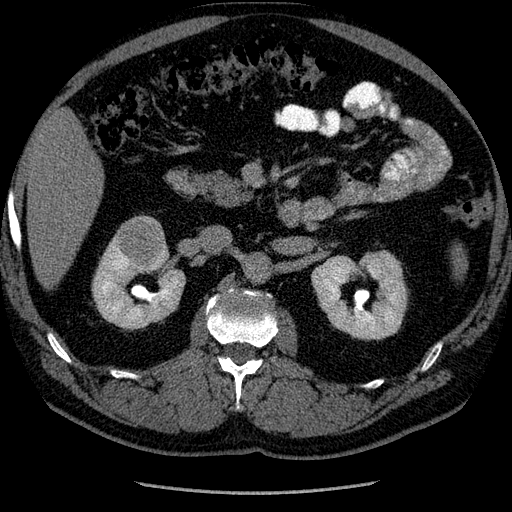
Picture 1: Axial slice of a contrast-enhanced CT (delayed phase), soft-tissue window (W 450, L 110).
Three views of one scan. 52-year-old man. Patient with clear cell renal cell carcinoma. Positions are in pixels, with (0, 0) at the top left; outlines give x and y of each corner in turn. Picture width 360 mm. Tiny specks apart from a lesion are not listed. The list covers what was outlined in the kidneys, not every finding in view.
Right kidney (part 1 of 2): <outline>115 234 118 251 133 270 144 272 157 267 169 251 177 258 176 267 186 277 177 309 163 321 151 323 143 329 127 331 107 322 99 314 93 300 93 275 100 256</outline>. The picture shows the right kidney (part 2 of 2), <outline>138 215 148 215 155 218 157 221 153 218 147 217 146 215</outline>. A right renal mass is seen (40 × 35 mm); <outline>134 216 145 216 153 219 162 228 167 253 162 262 153 269 134 270 117 249 115 238 117 229</outline>. The left kidney is seen (75 × 66 mm); <outline>387 251 399 260 407 290 406 308 398 331 382 339 364 340 336 329 318 304 311 285 312 270 327 258 336 255 346 255 356 261 368 252</outline>.
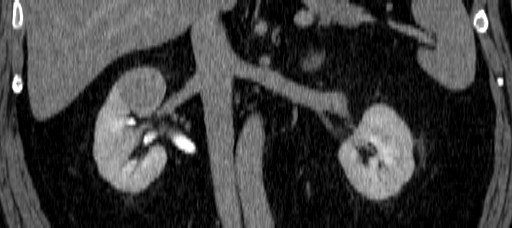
Picture 2: Delayed-phase CT, coronal reformat, soft-tissue window.
Right kidney: <outline>114 83 117 99 134 114 150 113 163 103 172 112 173 119 168 113 150 119 156 127 162 122 175 129 174 141 162 134 155 139 164 147 166 162 159 177 148 187 133 195 112 187 100 177 93 155 97 114</outline>. The picture shows a right renal mass, 36 × 35 mm; <outline>145 64 156 68 163 75 165 91 159 105 151 113 135 113 122 106 117 98 115 83 123 72</outline>. The left kidney is seen (70 × 54 mm); <outline>373 103 384 103 393 107 411 132 414 169 409 180 402 186 397 194 377 202 365 198 353 187 341 166 338 151 342 140 358 123 367 107</outline>.
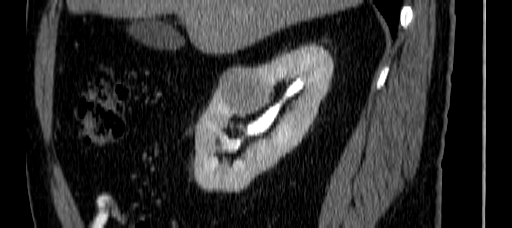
Picture 3: Contrast-enhanced CT (delayed phase), sagittal reformat, soft-tissue window.
A right renal mass is seen (39 mm in long axis); <outline>240 64 245 68 257 68 267 75 271 91 265 106 255 113 237 113 224 106 216 87 227 68</outline>. The right kidney is seen; <outline>305 43 318 43 329 50 334 62 330 88 319 104 314 123 299 145 240 191 207 191 199 187 194 180 192 169 194 129 215 90 224 106 236 114 246 115 231 118 234 123 241 122 246 124 257 117 257 111 258 114 261 113 262 108 271 98 269 79 257 65 271 59 283 50 295 50</outline>.
Whole right renal mass: 40 × 37 mm across and 35 mm from top to bottom; volume about 25 mL. Pathologic stage pT1a, which fits its size.